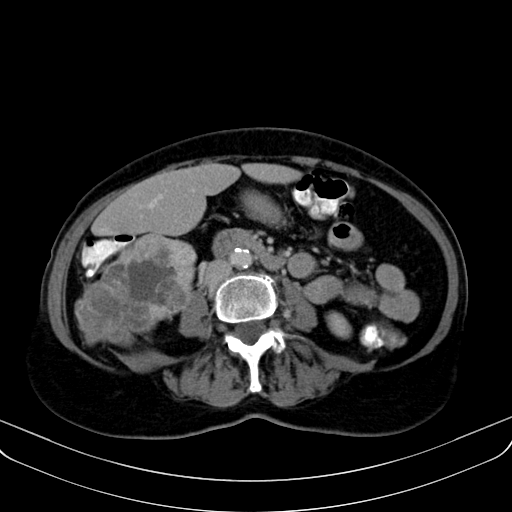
Picture 1: Venous-phase CT, axial slice, soft-tissue window (W 400, L 90).
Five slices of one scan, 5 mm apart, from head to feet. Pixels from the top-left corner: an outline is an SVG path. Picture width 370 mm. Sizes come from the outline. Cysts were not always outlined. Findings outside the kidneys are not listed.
The picture shows a tumor in the right kidney, 10.4 × 6.0 cm, about 70 HU; outline M149 233L192 245L196 254L190 300L185 308L169 319L159 321L148 333L134 334V341L129 347L101 340L92 345L86 344L78 326L75 303L84 287L100 279L105 266L113 261L121 250Z. The left kidney is seen (2.4 cm in long axis, averaging 95 HU); outline M334 311L343 315L351 327V333L349 337H340L330 331L326 320L327 312Z.
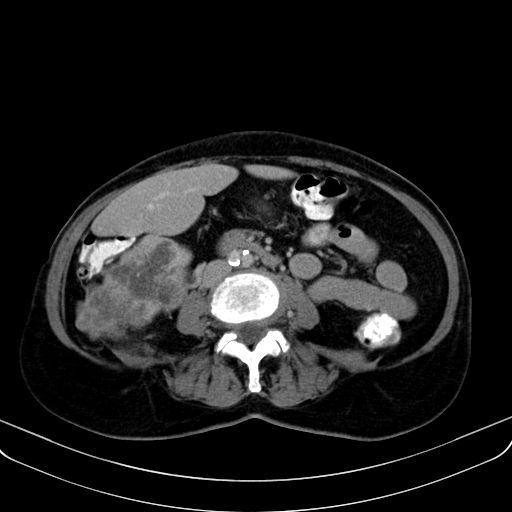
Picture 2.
The picture shows a tumor in the right kidney, 9.9 cm in long axis, about 60 HU; outline M152 235L168 238L191 251L187 292L180 306L168 311L161 310L141 328L128 326L121 335L106 334L91 338L76 326L77 306L85 299L87 285L102 283L106 269L143 237Z.
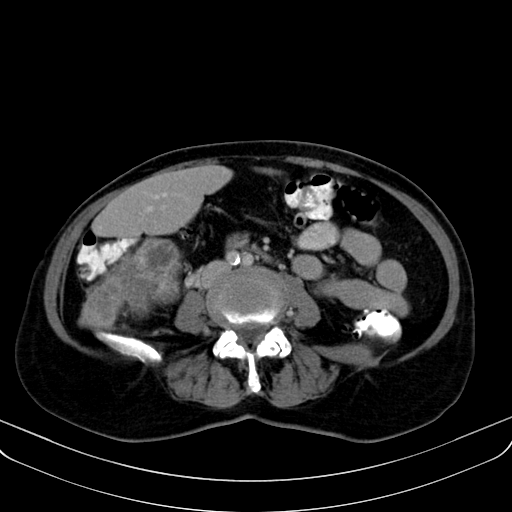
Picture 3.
A tumor in the right kidney is seen (8.8 × 4.7 cm, averaging 65 HU); outline M147 239H165L174 243L180 254L181 268L177 276L180 286L179 297L168 303H155L142 317L127 309L122 310L110 327L82 324L80 319L89 288L100 282L122 257L132 253Z.
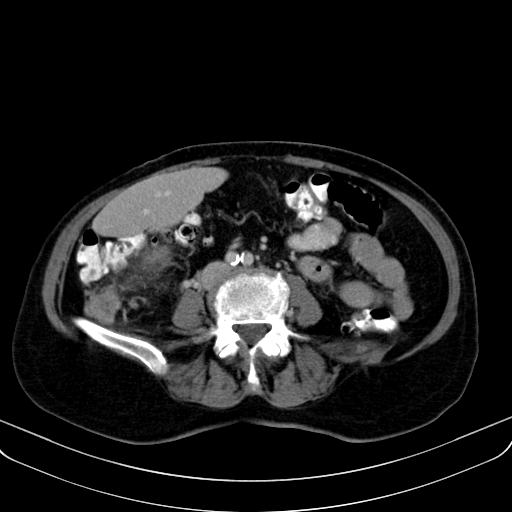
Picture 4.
The edge of the tumor in the right kidney (part 1 of 2) is seen (3.2 × 2.5 cm); outline M116 283L119 288L120 305L114 314L112 323L104 324L87 316L84 311V306L90 294L93 292L100 290L105 285Z. The picture shows the edge of the tumor in the right kidney (part 2 of 2), 4.7 × 2.1 cm; outline M161 244L171 246V264L159 277L139 286L135 290L123 289L120 283L131 273V267L137 263L144 249Z.
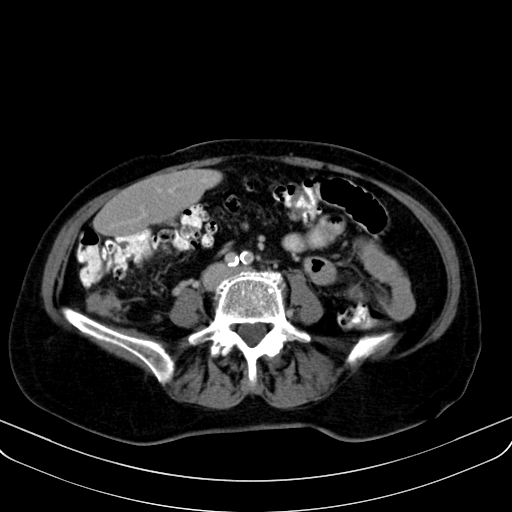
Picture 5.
The picture shows the edge of the tumor in the right kidney, 2.2 × 1.5 cm; outline M110 293L114 295L117 301L116 307L105 316L88 310L87 305L89 299L92 297H101Z.
Pathology of the tumor in the right kidney: clear cell renal cell carcinoma.